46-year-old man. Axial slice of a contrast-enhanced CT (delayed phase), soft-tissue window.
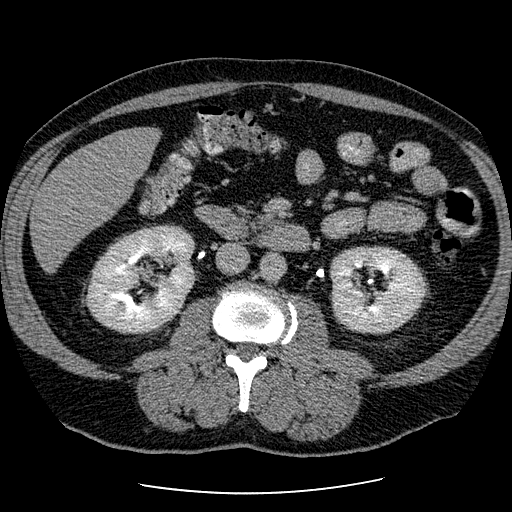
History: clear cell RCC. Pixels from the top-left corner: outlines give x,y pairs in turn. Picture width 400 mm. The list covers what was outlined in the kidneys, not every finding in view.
FINDINGS:
1. The right kidney is seen (10.0 cm in long axis); outline (171,225,184,228,195,244,190,260,196,277,180,312,167,323,143,333,122,333,96,320,86,304,87,287,96,261,109,244,140,228).
2. Left kidney: 7.9 cm in long axis; outline (360,246,380,246,406,254,420,269,426,284,420,308,411,319,386,333,359,332,339,323,332,309,332,282,329,274,331,261,338,253).